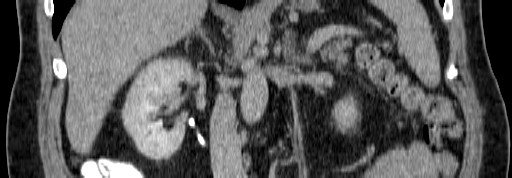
Coronal reformat of a contrast-enhanced CT (delayed phase), soft-tissue window (W 350, L 50).
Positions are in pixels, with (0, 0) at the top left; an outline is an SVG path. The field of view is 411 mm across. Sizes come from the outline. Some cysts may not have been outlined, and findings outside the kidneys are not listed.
The right kidney is seen (87 × 54 mm); outline M177 56L191 62L198 83L188 86L182 81L179 85L183 101L173 114L176 115L183 110L187 115L185 133L177 152L169 158L157 161L138 152L122 123L121 110L136 75L154 59Z. Left kidney: 30 × 21 mm; outline M345 97H351L355 100L358 113V120L354 127L349 128L343 133L335 123L333 111L339 100Z.